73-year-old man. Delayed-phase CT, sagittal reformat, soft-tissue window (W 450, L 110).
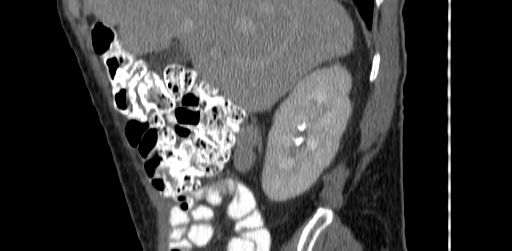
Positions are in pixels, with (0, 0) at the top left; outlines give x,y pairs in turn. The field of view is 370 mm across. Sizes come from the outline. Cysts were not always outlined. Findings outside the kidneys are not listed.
[{"finding": "right kidney", "details": "11.1 × 5.2 cm, mean 155 HU", "outline": "(340,64,347,69,351,76,349,97,352,107,346,129,340,137,338,150,329,165,306,191,283,202,275,202,268,198,262,185,267,141,275,111,297,83,315,69)"}]